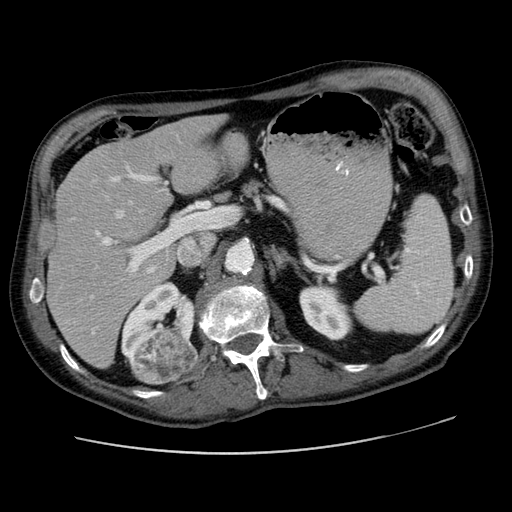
Picture 1: Contrast-enhanced CT, axial slice, soft-tissue window (W 450, L 110).
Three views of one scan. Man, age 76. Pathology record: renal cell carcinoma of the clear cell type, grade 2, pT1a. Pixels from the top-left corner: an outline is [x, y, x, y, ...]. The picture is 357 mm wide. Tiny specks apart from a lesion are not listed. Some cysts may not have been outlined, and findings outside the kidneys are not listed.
The picture shows the right kidney, averaging 210 HU; outline [172, 283, 193, 304, 194, 320, 190, 342, 181, 333, 167, 327, 147, 331, 134, 341, 129, 360, 120, 349, 122, 331, 128, 315, 156, 286]. Mass in the middle part of the right kidney: 48 × 38 mm, about 130 HU; outline [164, 328, 180, 333, 196, 350, 197, 359, 194, 368, 180, 378, 162, 384, 149, 384, 134, 378, 129, 362, 134, 341, 144, 333]. The picture shows the left kidney, 45 × 32 mm, averaging 215 HU; outline [313, 286, 336, 288, 352, 320, 352, 330, 340, 339, 331, 339, 305, 321, 299, 297, 302, 289].
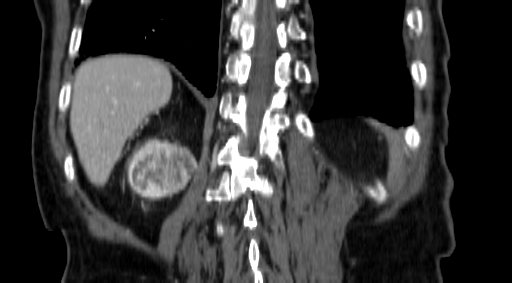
Picture 2: Contrast-enhanced CT, coronal reformat, soft-tissue window (W 450, L 110).
The picture shows the right kidney, outline [130, 159, 128, 175, 130, 185, 134, 190, 133, 191, 127, 180, 127, 168]. A mass in the middle part of the right kidney is seen (49 × 42 mm, averaging 140 HU); outline [148, 140, 179, 143, 194, 155, 197, 165, 184, 188, 171, 196, 155, 200, 135, 192, 129, 174, 134, 151].
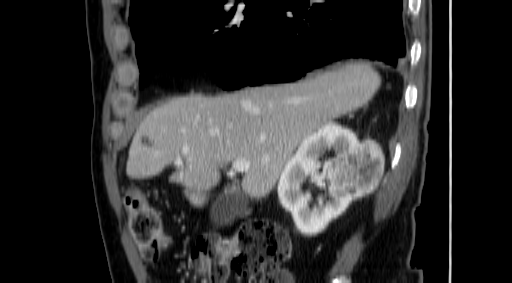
Picture 3: Contrast-enhanced CT, sagittal reformat, soft-tissue window (W 450, L 110).
The right kidney is seen; outline [328, 122, 338, 122, 352, 129, 358, 141, 332, 158, 327, 169, 328, 185, 332, 192, 339, 197, 355, 199, 339, 217, 329, 222, 323, 231, 313, 235, 304, 235, 297, 229, 289, 212, 284, 210, 277, 194, 279, 179, 285, 165, 305, 137]. The picture shows a mass in the middle part of the right kidney, 48 mm in long axis, about 135 HU; outline [360, 140, 377, 140, 382, 147, 384, 156, 384, 170, 377, 189, 367, 196, 356, 199, 352, 196, 339, 196, 332, 192, 329, 184, 328, 169, 332, 158].
Over the whole scan the mass in the middle part of the right kidney measures 48 × 38 × 45 mm (long axis, short axis, height), about 41 mL.